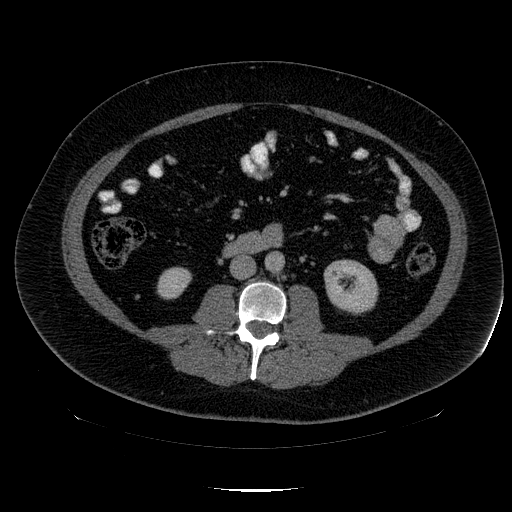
Axial slice of a contrast-enhanced CT, soft-tissue window (W 450, L 110).
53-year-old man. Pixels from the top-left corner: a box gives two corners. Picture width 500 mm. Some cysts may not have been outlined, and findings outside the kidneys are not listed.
[{"finding": "right kidney", "details": "39 mm in long axis", "box": "x1=156 y1=267 x2=191 y2=299"}, {"finding": "left kidney", "details": "61 × 50 mm", "box": "x1=323 y1=259 x2=378 y2=314"}]